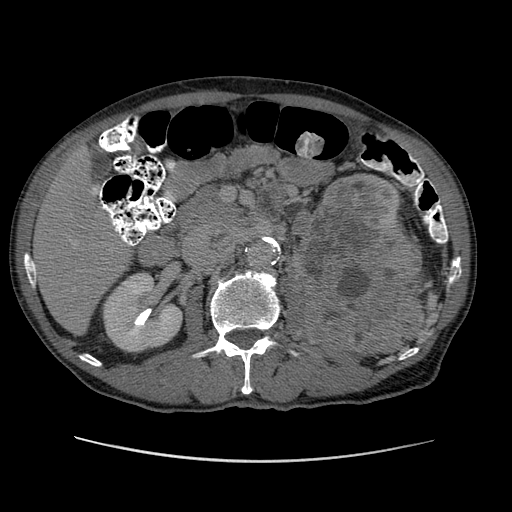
Delayed-phase CT, axial slice, soft-tissue window (W 450, L 110).
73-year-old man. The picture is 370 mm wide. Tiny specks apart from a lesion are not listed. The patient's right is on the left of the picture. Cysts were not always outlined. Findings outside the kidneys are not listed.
- Right kidney: 60 × 59 mm, mean 165 HU
- Tumor in the left kidney: 133 mm in long axis, averaging 75 HU
- Left kidney: mean 130 HU
Pathology of the tumor in the left kidney: clear cell renal cell carcinoma.